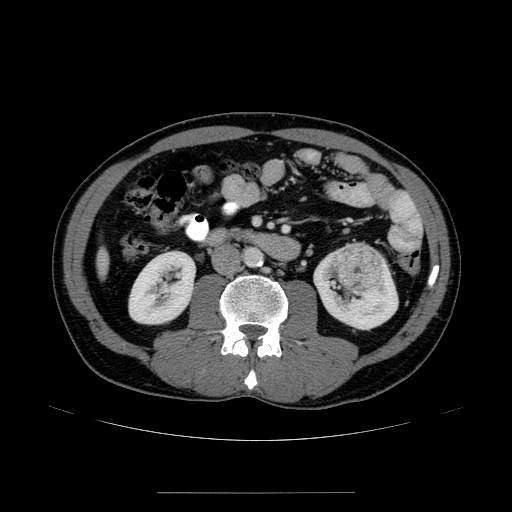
Picture 1: Contrast-enhanced CT, axial slice, soft-tissue window (W 400, L 90).
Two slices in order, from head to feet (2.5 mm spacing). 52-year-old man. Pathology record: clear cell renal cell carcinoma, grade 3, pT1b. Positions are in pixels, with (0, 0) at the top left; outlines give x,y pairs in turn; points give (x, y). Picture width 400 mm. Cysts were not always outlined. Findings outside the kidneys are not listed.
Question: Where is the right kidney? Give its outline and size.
Answer: Outline (178,251,189,254,196,270,191,296,185,309,167,323,134,322,129,314,128,300,135,278,146,263,164,252), 6.8 cm in long axis.
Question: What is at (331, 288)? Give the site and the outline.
Answer: Left kidney; outline (340,248,335,259,337,278,345,290,355,295,377,289,387,264,398,299,396,312,391,318,364,330,342,323,329,315,313,280,314,271,325,254).
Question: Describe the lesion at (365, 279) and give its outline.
Answer: Left renal mass, 4.3 × 4.0 cm, averaging 135 HU; outline (365,242,384,255,386,266,381,282,376,289,364,294,356,294,346,290,340,282,337,274,337,254,348,243).
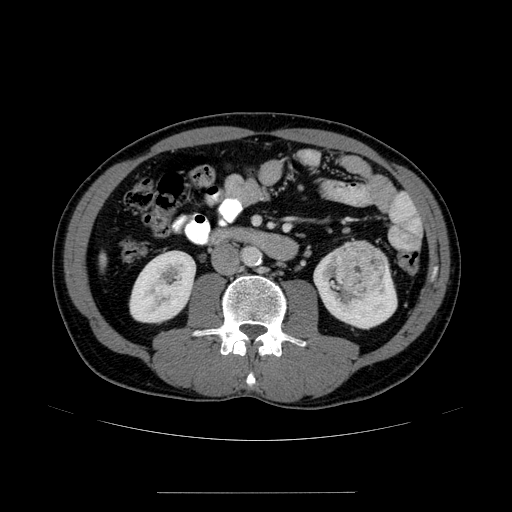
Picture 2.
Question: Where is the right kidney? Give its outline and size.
Answer: Outline (179,251,189,254,196,268,189,297,180,313,160,323,144,323,134,320,130,313,129,302,133,284,146,263,164,252), 6.7 × 4.4 cm, averaging 185 HU.
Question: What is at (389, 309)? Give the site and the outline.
Answer: Left kidney; outline (339,247,335,254,334,275,342,291,351,297,365,298,376,291,389,268,396,291,397,304,396,311,388,320,370,328,359,328,340,321,326,310,314,283,313,274,320,259,327,252).
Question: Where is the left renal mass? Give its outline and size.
Answer: Outline (353,240,365,240,379,248,387,256,389,265,379,287,364,297,351,296,344,292,335,275,336,254,339,248), 4.6 cm in long axis, mean 140 HU.